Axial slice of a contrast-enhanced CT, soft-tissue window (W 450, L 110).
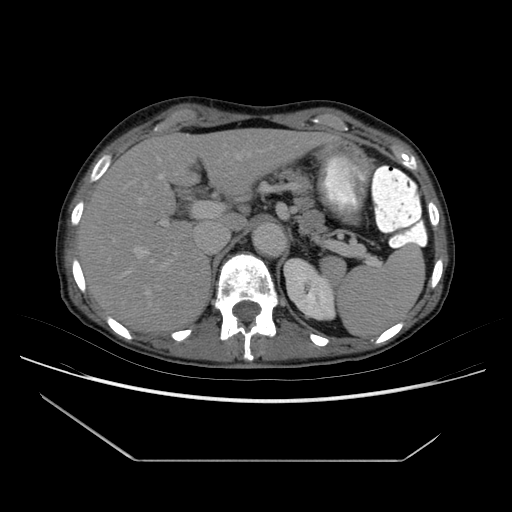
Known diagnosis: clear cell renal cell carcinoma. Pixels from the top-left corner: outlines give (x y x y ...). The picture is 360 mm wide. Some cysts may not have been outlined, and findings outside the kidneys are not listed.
- Left kidney: 5.2 × 2.9 cm, averaging 180 HU; outline (298 258 306 261 327 280 333 291 335 314 333 319 320 320 308 317 289 298 284 266 288 259)